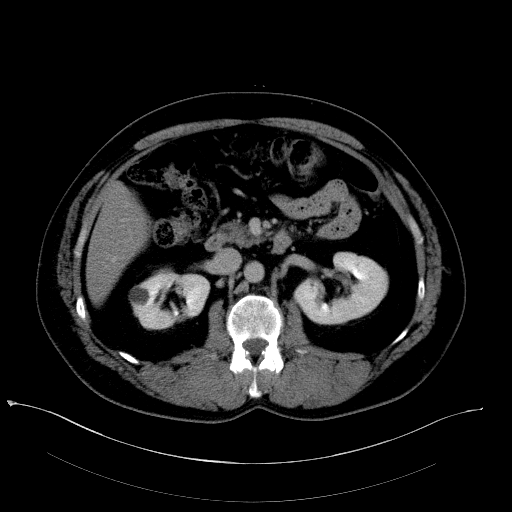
Picture 1: Contrast-enhanced CT, axial slice, soft-tissue window (W 300, L 70).
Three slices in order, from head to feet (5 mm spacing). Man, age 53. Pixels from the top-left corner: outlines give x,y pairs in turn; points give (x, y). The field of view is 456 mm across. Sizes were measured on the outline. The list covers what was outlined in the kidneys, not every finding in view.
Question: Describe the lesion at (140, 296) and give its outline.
Answer: Cyst in the right kidney, 20 × 19 mm, about 10 HU; outline (134,286,141,286,146,288,149,293,149,298,144,305,137,305,131,303,129,300,129,293).
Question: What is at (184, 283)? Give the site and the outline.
Answer: Right kidney, 74 mm in long axis; outline (167,267,178,274,203,275,209,280,210,290,199,314,176,323,172,327,149,330,142,327,133,313,131,303,144,306,150,298,146,288,137,285,156,270).
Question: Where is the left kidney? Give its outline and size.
Answer: Outline (337,252,365,256,386,271,388,286,378,306,362,317,341,324,313,322,292,296,296,286,312,272,324,268,333,268,333,257), 88 × 62 mm.
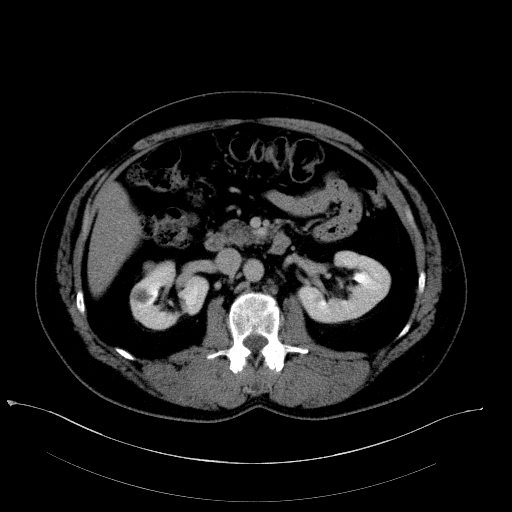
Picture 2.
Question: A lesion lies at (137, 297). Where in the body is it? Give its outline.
Answer: Cyst in the right kidney, 18 mm in long axis; outline (137,289,145,289,150,297,146,303,141,303,132,299,131,295,132,291).
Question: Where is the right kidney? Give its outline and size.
Answer: Outline (173,260,177,275,183,266,205,277,209,288,202,306,194,315,184,314,173,325,161,330,145,327,133,317,130,305,131,289,144,274,152,274,159,262), 74 mm in long axis.
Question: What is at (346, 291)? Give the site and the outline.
Answer: Left kidney, 87 × 62 mm; outline (342,250,353,251,375,259,386,268,391,281,386,296,369,311,351,320,332,323,318,322,308,316,296,295,303,280,321,271,327,264,330,266,327,271,331,276,327,278,320,274,319,279,327,290,335,292,335,276,346,278,353,272,351,269,339,269,333,265,334,254).
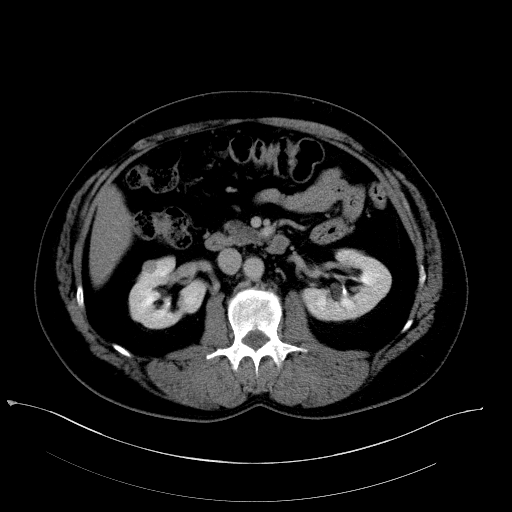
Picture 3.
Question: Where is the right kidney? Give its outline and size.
Answer: Outline (173,255,176,267,183,264,194,272,195,277,206,282,205,295,197,311,184,315,173,325,157,329,145,327,131,318,129,293,141,271,151,275,157,270,158,264,152,259), 75 × 59 mm.
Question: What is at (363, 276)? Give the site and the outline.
Answer: Left kidney, 83 × 64 mm; outline (339,248,363,251,386,266,391,276,391,285,386,295,369,311,354,319,318,319,307,311,302,300,301,291,321,274,328,262,334,260,334,252).